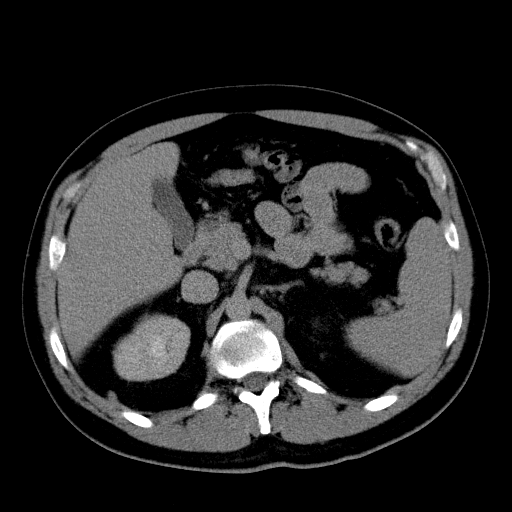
Picture 1: Delayed-phase CT, axial slice, soft-tissue window (W 300, L 70).
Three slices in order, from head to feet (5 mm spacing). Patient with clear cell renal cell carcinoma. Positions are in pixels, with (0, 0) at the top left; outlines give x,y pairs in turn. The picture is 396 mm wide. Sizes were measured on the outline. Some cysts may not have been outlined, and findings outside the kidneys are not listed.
FINDINGS: Right kidney: 6.7 cm in long axis, mean 90 HU; outline (144,314,169,315,189,327,189,344,183,361,174,372,160,378,138,381,121,377,113,367,114,345,131,332).
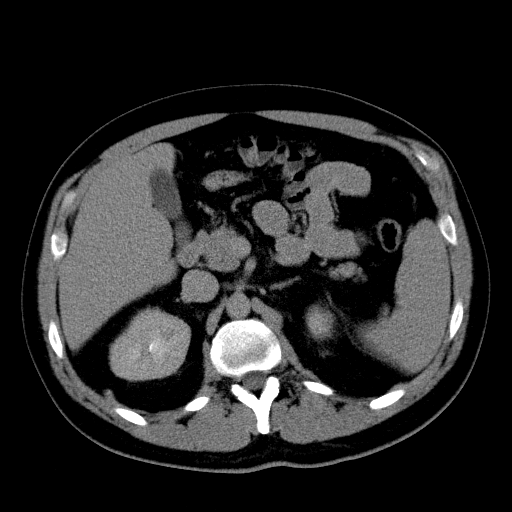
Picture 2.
FINDINGS:
1. The picture shows the right kidney, 6.9 × 5.6 cm, averaging 90 HU; outline (148,306,157,306,183,319,190,328,190,341,183,362,175,373,160,378,131,381,117,376,112,371,109,358,110,345,139,310).
2. Left kidney: 3.0 × 2.5 cm; outline (309,305,326,305,334,314,335,331,331,337,318,340,309,335,304,316).
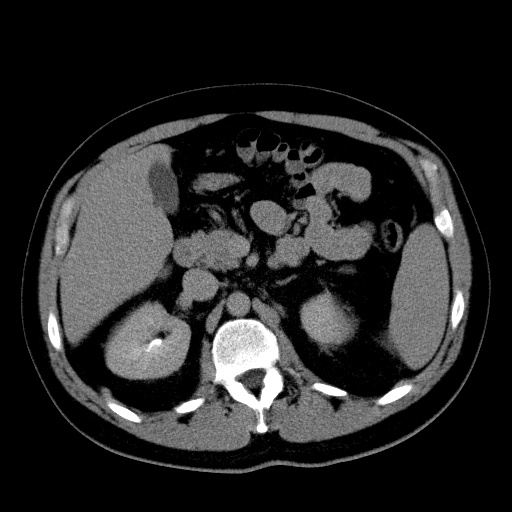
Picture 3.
FINDINGS:
1. The picture shows the right kidney, 7.1 cm in long axis, averaging 90 HU; outline (147,301,157,301,189,326,191,334,183,364,170,374,152,379,131,379,114,373,106,364,104,346,112,328,133,308).
2. Left kidney: 4.7 × 4.0 cm; outline (324,291,329,291,357,320,357,328,351,338,332,347,321,346,311,340,302,327,300,317,302,304).